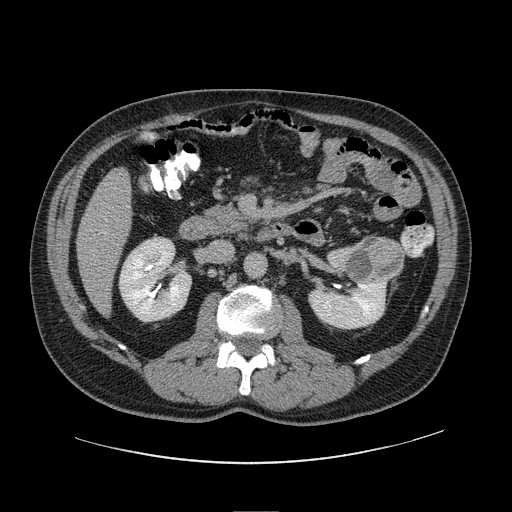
Picture 1: Axial slice of a delayed-phase CT, soft-tissue window (W 400, L 50).
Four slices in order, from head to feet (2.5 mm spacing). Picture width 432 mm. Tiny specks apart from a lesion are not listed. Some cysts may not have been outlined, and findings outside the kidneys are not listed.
- Right kidney: 7.5 × 6.2 cm, mean 145 HU
- Left kidney (part 1 of 2)
- Left kidney (part 2 of 2): 7.3 × 4.5 cm, about 135 HU
- Left renal mass: 5.2 × 4.0 cm, mean 65 HU
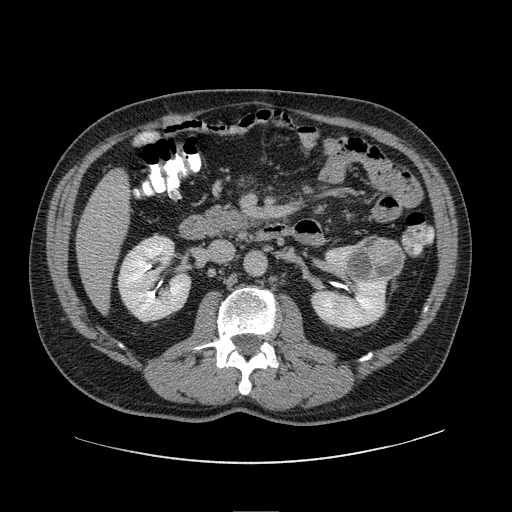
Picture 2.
- Right kidney: 7.6 × 6.2 cm
- Left kidney
- Left renal mass: 5.2 cm in long axis, mean 65 HU
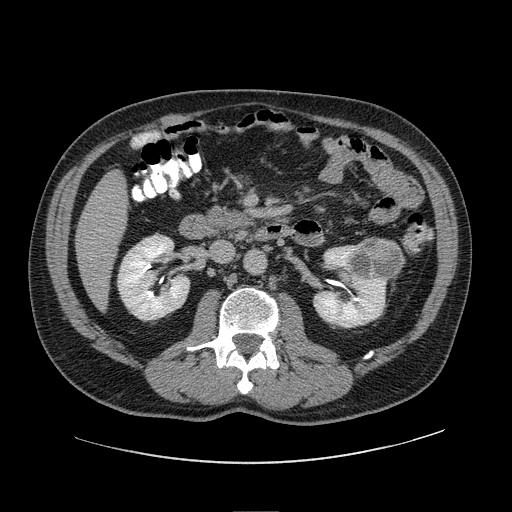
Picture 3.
- Right kidney: 7.5 × 6.2 cm
- Left kidney: 7.3 × 6.3 cm
- Left renal mass: 4.9 × 3.7 cm, averaging 60 HU
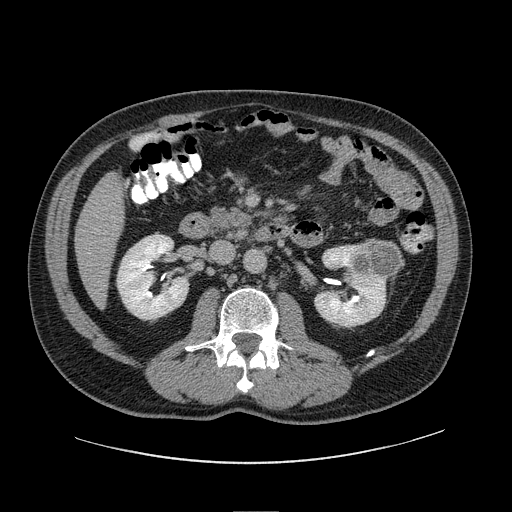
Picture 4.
- Right kidney: 7.5 × 6.2 cm
- Left kidney: 7.2 × 5.9 cm, mean 150 HU
- Left renal mass: 4.7 × 3.4 cm, about 55 HU
The left renal mass proved to be renal cell carcinoma of the clear cell type.